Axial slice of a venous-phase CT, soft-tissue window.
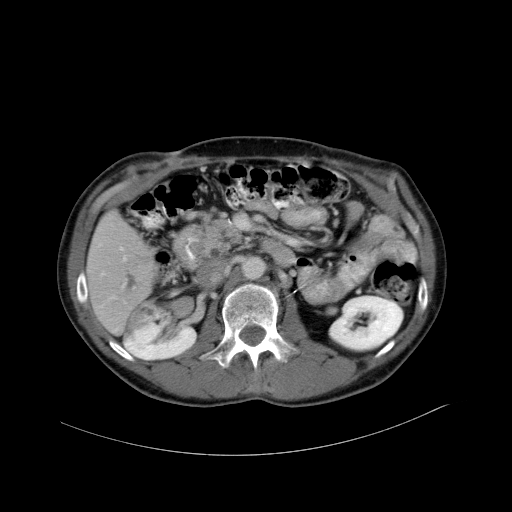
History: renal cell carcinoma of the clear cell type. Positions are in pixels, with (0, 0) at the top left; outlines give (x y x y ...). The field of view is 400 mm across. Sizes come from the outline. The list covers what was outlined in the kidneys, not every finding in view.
The region outlined for the mass in the lower pole of the right kidney is seen; outline (147 313 152 314 155 318 159 319 160 320 159 323 154 324 157 329 157 331 156 335 152 337 151 337 155 329 148 325 147 322 143 321 142 319 143 315). The right kidney is seen (5.8 × 4.4 cm); outline (153 304 181 311 190 318 196 333 191 347 173 357 152 360 135 356 125 347 124 337 139 323 135 321 136 314). The picture shows the left kidney, 6.2 × 4.3 cm; outline (369 295 396 301 403 311 402 322 396 334 378 347 353 351 337 345 329 338 328 328 339 315 337 311 347 300).